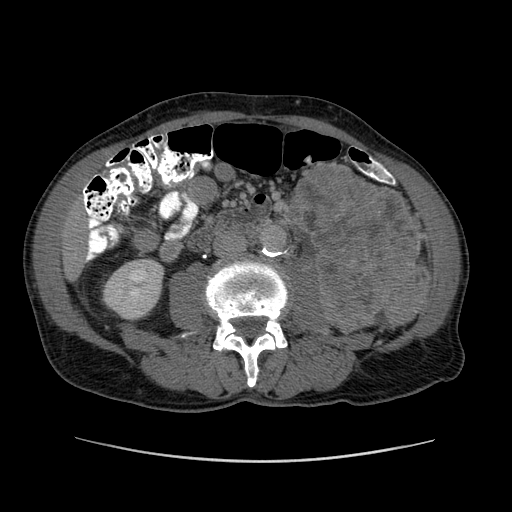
Picture 1: Delayed-phase CT, axial slice, soft-tissue window.
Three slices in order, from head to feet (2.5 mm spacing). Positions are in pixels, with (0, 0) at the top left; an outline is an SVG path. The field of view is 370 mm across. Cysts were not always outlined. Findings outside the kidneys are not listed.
- Right kidney: 50 × 40 mm; outline M153 259L162 265L164 272L158 301L142 318H121L103 300L107 280L113 271L131 260Z
- Tumor in the left kidney: 134 × 91 mm; outline M318 162L345 165L369 183L401 192L407 200L411 212L420 221V252L431 272L426 302L411 322L395 327L373 325L345 333L326 321L319 299L313 257L305 252L301 232L287 213L291 195L305 170Z
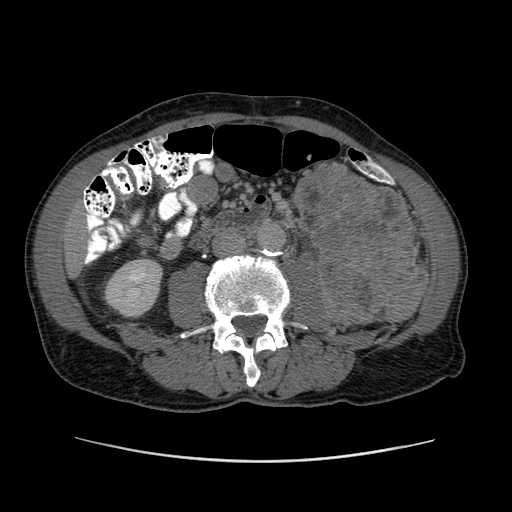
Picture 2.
- Right kidney: 47 × 37 mm; outline M152 259L162 270L157 297L153 306L139 316H123L106 301L107 283L116 269L130 260Z
- Tumor in the left kidney: 131 mm in long axis; outline M324 161L338 162L367 182L399 191L405 198L410 215L416 223L419 257L427 266L429 277L427 288L413 318L400 323L374 321L343 329L327 317L321 297L317 259L313 250L303 244L304 236L297 223L299 214L292 202L297 184L306 171Z
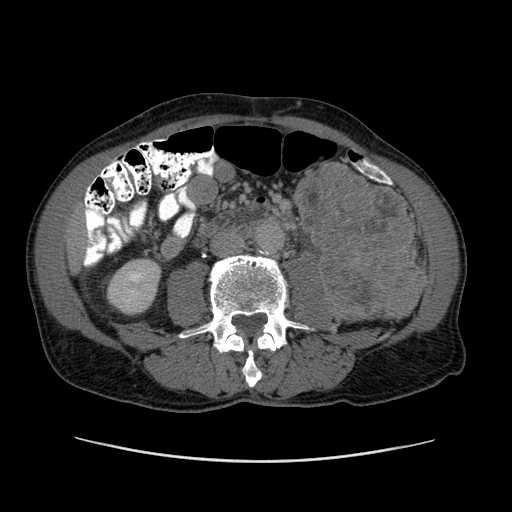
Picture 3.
- Right kidney: 45 × 36 mm; outline M132 259H151L159 265L161 271L156 295L151 305L135 314L119 311L107 297V287L112 276L120 266Z
- Tumor in the left kidney: 128 × 79 mm; outline M323 162L344 164L369 183L399 192L407 201V212L415 224L418 255L427 276V284L409 316L398 321L378 318L350 323L332 318L318 271V253L308 244L299 227L300 217L293 198L301 177Z
The tumor in the left kidney proved to be clear cell renal cell carcinoma.